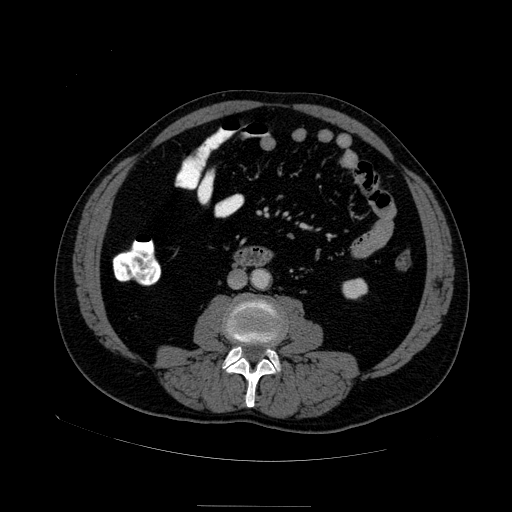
Picture 1: Axial slice of a contrast-enhanced CT, soft-tissue window.
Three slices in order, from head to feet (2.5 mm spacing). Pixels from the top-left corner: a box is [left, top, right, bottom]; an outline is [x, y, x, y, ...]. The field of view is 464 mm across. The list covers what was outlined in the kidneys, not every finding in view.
[{"finding": "left kidney", "details": "2.5 × 2.1 cm", "outline": "[356, 278, 362, 278, 367, 284, 367, 293, 356, 299, 346, 298, 342, 291, 343, 282]"}]
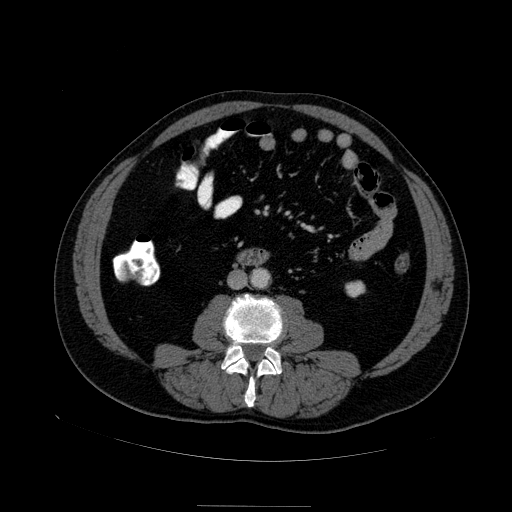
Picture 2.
[{"finding": "left kidney", "details": "2.1 × 1.6 cm", "outline": "[357, 280, 362, 281, 365, 286, 365, 292, 356, 297, 351, 297, 346, 295, 344, 289, 345, 283, 348, 281]"}]
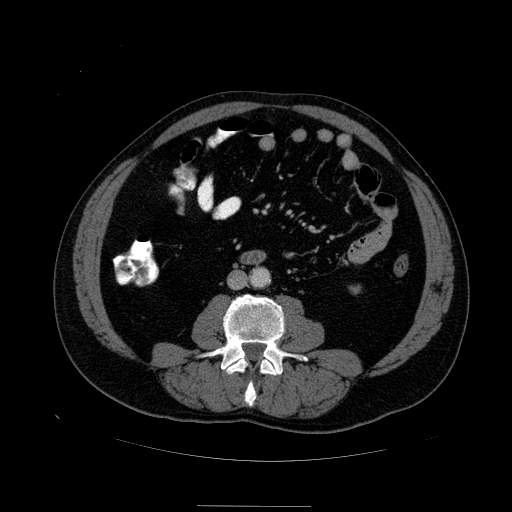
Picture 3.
[{"finding": "left kidney", "details": "1.2 × 0.9 cm", "box": "[348, 285, 360, 294]"}]